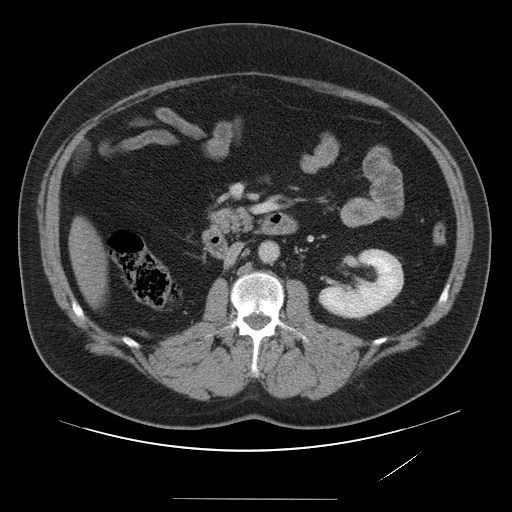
Picture 1: Contrast-enhanced CT, axial slice, soft-tissue window.
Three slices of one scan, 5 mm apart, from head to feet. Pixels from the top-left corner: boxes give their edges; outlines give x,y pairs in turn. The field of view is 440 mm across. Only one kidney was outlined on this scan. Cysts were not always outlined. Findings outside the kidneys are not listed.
The picture shows the left kidney (part 1 of 2), 5 mm in long axis; box (left=344, top=271, right=349, bottom=274). The left kidney (part 2 of 2) is seen (78 × 53 mm); outline (367,249,388,251,400,261,403,274,401,291,391,303,363,318,345,318,326,311,320,304,319,292,328,285,326,281,328,278,342,284,352,282,354,275,373,280,370,267,346,265,351,256,356,257).
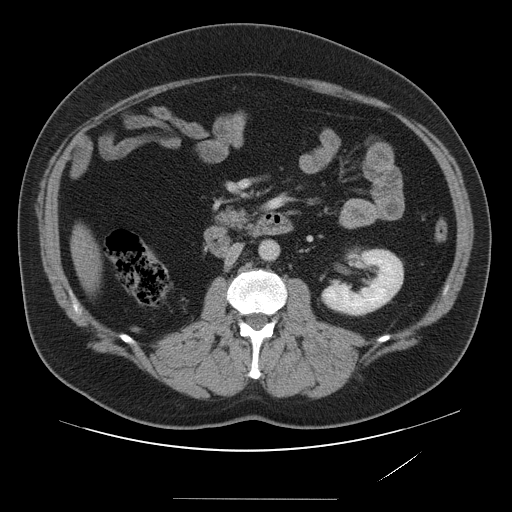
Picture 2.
The picture shows the left kidney (part 1 of 2), outline (341,264,351,272,345,274,336,268,337,265). The left kidney (part 2 of 2) is seen (77 mm in long axis); outline (356,248,390,251,401,260,403,280,400,290,387,304,358,316,333,311,324,305,320,298,321,292,331,279,339,279,351,284,355,291,362,284,361,278,375,275,371,270,349,266,346,259,348,251).
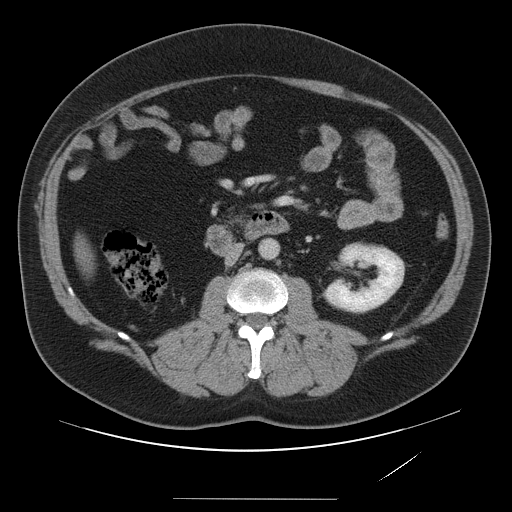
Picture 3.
The picture shows the left kidney, 75 × 61 mm; outline (357,242,381,245,393,251,404,264,403,279,399,289,387,302,359,313,329,305,323,292,333,279,344,278,352,283,352,288,355,290,360,283,366,285,366,279,376,277,373,265,366,268,354,266,351,269,359,271,359,276,335,269,340,250,347,244).